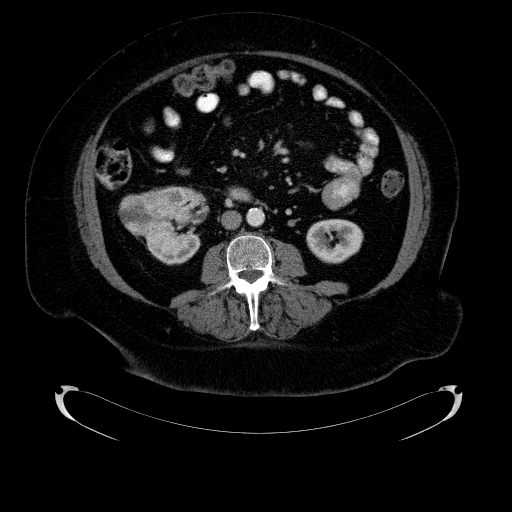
Picture 1: Contrast-enhanced CT, axial slice, soft-tissue window (W 400, L 90).
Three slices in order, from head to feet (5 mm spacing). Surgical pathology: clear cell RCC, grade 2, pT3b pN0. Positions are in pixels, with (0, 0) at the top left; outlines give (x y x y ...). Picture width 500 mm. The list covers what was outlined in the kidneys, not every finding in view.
Region outlined for the tumor in the middle part of the right kidney: outline (156 191 170 204 170 219 157 233 135 236 121 221 118 214 119 204 128 194). Right kidney: outline (172 186 190 188 202 194 204 198 203 203 194 208 198 211 198 222 193 232 199 237 200 246 183 263 169 265 151 255 144 237 161 231 171 219 171 204 156 190). The picture shows the left kidney, 56 mm in long axis; outline (342 219 358 225 363 236 358 251 339 263 327 263 310 251 306 239 307 230 318 221).
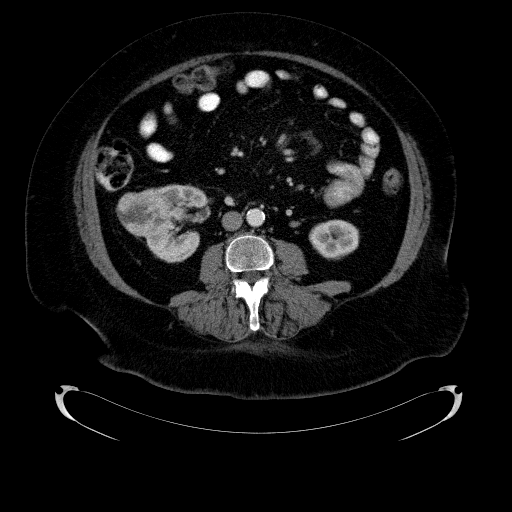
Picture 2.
The region outlined for the tumor in the middle part of the right kidney is seen; outline (153 188 167 202 168 221 157 233 149 236 135 236 119 220 116 210 118 201 128 192 137 193). The picture shows the right kidney, outline (169 184 190 185 203 191 207 201 201 208 188 209 189 214 200 211 199 220 197 222 185 222 177 234 189 230 196 231 199 234 199 243 190 256 182 261 169 263 154 256 145 238 160 232 170 216 167 202 154 188). The left kidney is seen (50 mm in long axis); outline (340 220 352 224 359 232 358 245 352 252 337 259 323 256 313 247 309 238 310 231 317 224).
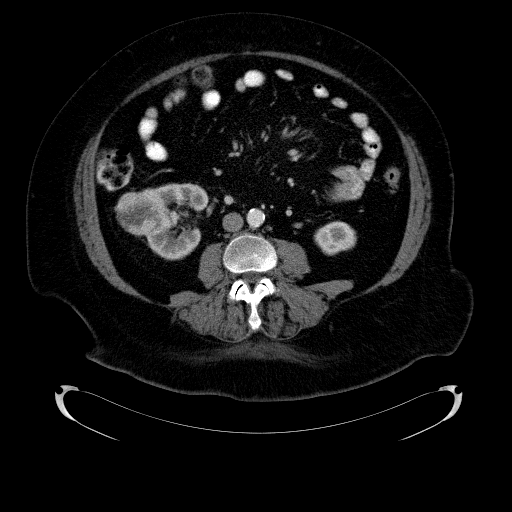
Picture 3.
Region outlined for the tumor in the middle part of the right kidney: outline (151 188 163 201 167 218 160 229 148 235 136 236 125 230 118 222 115 206 123 194). The right kidney is seen; outline (166 184 196 184 206 191 206 206 199 216 193 209 185 204 178 208 187 211 188 214 182 217 183 223 192 227 192 221 196 219 200 239 190 253 183 258 165 259 151 250 145 236 161 229 168 217 163 201 152 188). Left kidney: 42 mm in long axis; outline (335 221 348 224 355 231 355 245 349 249 331 255 323 253 314 239 316 230).